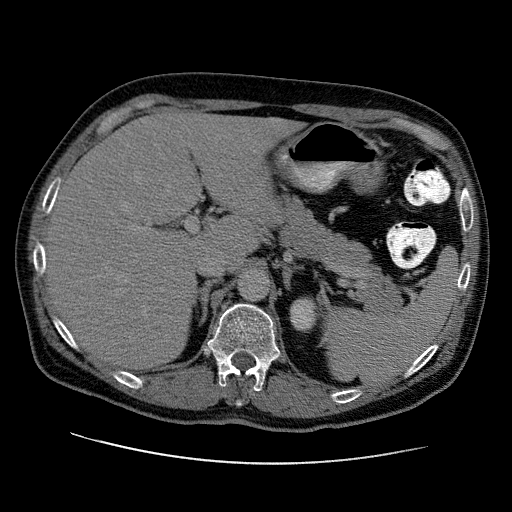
Axial slice of a delayed-phase CT, soft-tissue window (W 450, L 110).
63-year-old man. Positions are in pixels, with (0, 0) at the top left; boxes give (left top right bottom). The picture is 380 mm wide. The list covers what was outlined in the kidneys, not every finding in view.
- Left kidney: 26 mm in long axis, mean 140 HU; box (289 297 319 331)